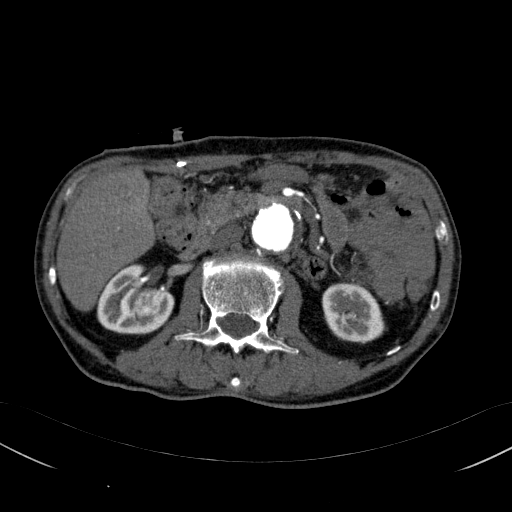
Picture 1: Arterial-phase CT, axial slice, soft-tissue window (W 450, L 110), mean of 3 thin slices.
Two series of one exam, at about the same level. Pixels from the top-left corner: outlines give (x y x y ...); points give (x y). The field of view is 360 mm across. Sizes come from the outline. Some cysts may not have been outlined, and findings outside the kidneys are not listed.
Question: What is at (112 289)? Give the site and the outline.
Answer: Right kidney; outline (139 263 158 276 154 286 158 288 164 285 172 294 174 301 171 313 157 329 147 333 130 334 109 330 100 324 97 317 100 295 115 273 131 264).
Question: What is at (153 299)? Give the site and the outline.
Answer: Region outlined for the mass in the right kidney; outline (143 289 153 289 160 294 160 305 157 314 145 317 136 315 131 307 134 293).
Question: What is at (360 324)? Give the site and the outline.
Answer: Left kidney, 5.0 × 3.9 cm; outline (337 284 351 284 368 290 381 312 384 325 381 335 363 342 337 337 324 317 322 297 325 290).
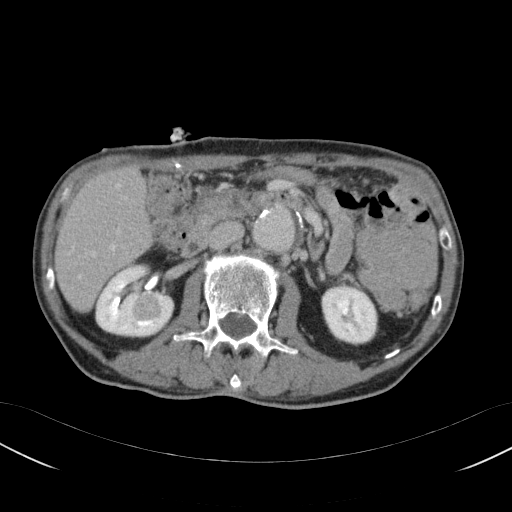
Picture 2: Axial slice of a contrast-enhanced CT, soft-tissue window (W 400, L 50).
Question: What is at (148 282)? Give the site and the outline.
Answer: Right kidney, 5.7 × 5.2 cm; outline (136 263 147 264 159 278 157 289 163 285 173 301 169 320 157 333 146 336 123 336 104 331 95 318 96 304 103 287 118 272).
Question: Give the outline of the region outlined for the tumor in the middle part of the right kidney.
Answer: Outline (146 292 156 295 160 305 159 315 149 320 133 319 131 314 131 305 134 295).
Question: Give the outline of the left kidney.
Answer: Outline (337 286 349 286 367 294 377 311 377 333 370 341 355 345 340 340 331 334 324 320 321 305 322 295 326 289), 4.8 × 3.8 cm, mean 165 HU.
Tissue diagnosis of the mass in the right kidney: chromophobe RCC.